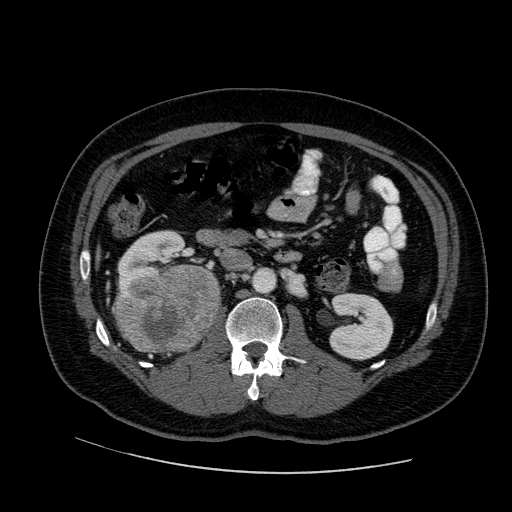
Picture 1: Axial slice of a contrast-enhanced CT, soft-tissue window (W 450, L 110).
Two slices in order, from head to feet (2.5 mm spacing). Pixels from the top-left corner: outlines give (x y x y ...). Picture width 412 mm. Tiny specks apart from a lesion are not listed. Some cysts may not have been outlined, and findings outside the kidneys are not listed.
[{"finding": "right kidney", "outline": "(159 230 172 230 183 237 194 262 188 261 184 256 176 257 174 260 178 264 158 270 148 269 135 273 118 288 118 260 135 240)"}, {"finding": "region outlined for the tumor in the right kidney", "outline": "(181 264 200 266 212 271 220 287 221 303 211 326 195 347 181 352 139 351 120 335 111 309 118 289 134 273 158 271)"}, {"finding": "left kidney", "details": "5.9 cm in long axis, averaging 190 HU", "outline": "(336 295 367 295 380 302 392 323 390 340 385 349 370 358 356 360 339 354 331 348 329 339 336 327 361 323 363 319 359 315 337 314 332 303)"}]
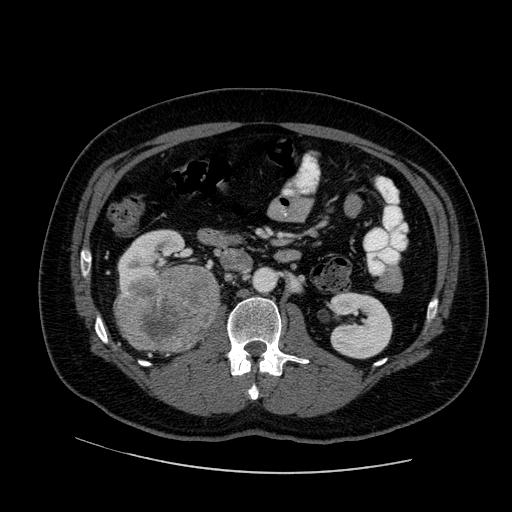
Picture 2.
[{"finding": "right kidney", "outline": "(158 229 171 229 178 231 185 240 186 246 190 248 192 253 191 256 194 258 194 262 190 263 193 264 185 263 179 257 170 256 167 258 169 261 178 262 180 264 164 267 158 271 146 270 136 272 119 290 117 262 119 256 132 240 146 232)"}, {"finding": "region outlined for the tumor in the right kidney", "outline": "(182 264 198 265 212 271 219 285 220 304 203 338 193 348 175 353 140 350 131 347 120 334 113 306 117 295 132 275 145 271 159 272 164 268)"}, {"finding": "left kidney", "details": "5.9 cm in long axis, about 190 HU", "outline": "(354 293 377 299 386 309 391 324 390 338 384 349 362 359 350 357 333 348 331 335 337 325 343 323 361 324 365 317 360 311 336 315 331 308 333 296)"}]
Tissue diagnosis of the tumor in the right kidney: clear cell renal cell carcinoma.